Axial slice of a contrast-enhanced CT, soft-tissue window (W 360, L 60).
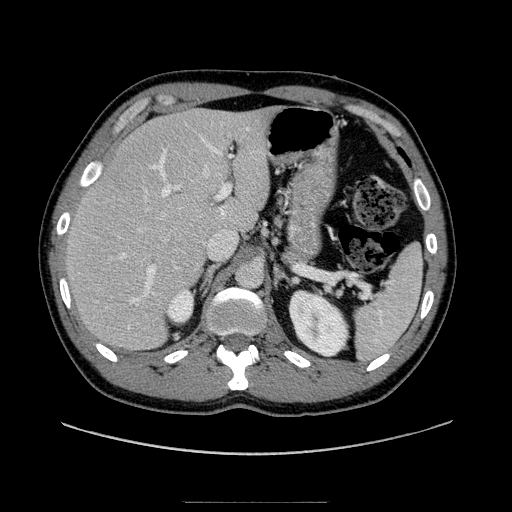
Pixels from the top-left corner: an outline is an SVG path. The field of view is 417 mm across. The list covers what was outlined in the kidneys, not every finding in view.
The picture shows the right kidney, 3.1 cm in long axis, about 160 HU; outline M182 289H188L192 291L193 296L192 315L187 322L176 325L169 321L166 313L169 301Z. The left kidney is seen (6.2 × 4.2 cm, mean 160 HU); outline M297 290L324 297L342 312L348 324L349 335L343 349L329 356L319 354L297 338L288 308L290 298Z.